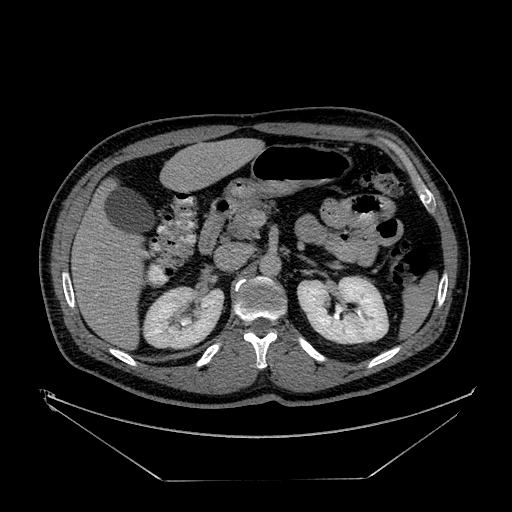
Picture 1: Contrast-enhanced CT, axial slice, soft-tissue window (W 400, L 90).
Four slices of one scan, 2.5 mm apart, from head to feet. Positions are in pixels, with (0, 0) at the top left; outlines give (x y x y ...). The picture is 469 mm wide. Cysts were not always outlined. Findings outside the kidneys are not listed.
| Finding | Details | Position |
|---|---|---|
| Right kidney | 8.4 cm in long axis | outline (202 285 223 291 223 308 209 334 196 345 181 349 158 348 146 341 143 336 143 321 150 305 162 292 179 286 192 288) |
| Left kidney | 9.2 cm in long axis | outline (347 276 367 279 377 288 385 306 389 324 386 333 376 341 352 344 327 340 314 331 301 309 296 292 299 283 312 279 337 283) |
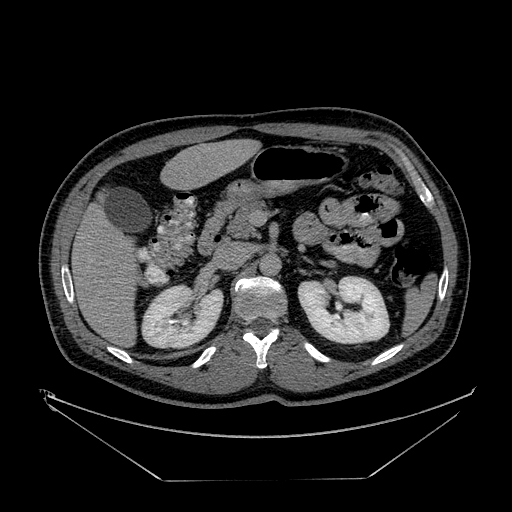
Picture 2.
| Finding | Details | Position |
|---|---|---|
| Right kidney | 8.4 × 5.8 cm | outline (180 284 189 287 197 284 218 288 222 291 223 304 219 318 201 341 177 349 158 348 144 340 141 329 143 314 152 298 165 288) |
| Left kidney | 9.2 × 6.7 cm | outline (347 276 366 278 381 293 389 320 388 331 375 341 344 344 327 339 314 331 301 307 297 293 300 283 329 280 337 283) |
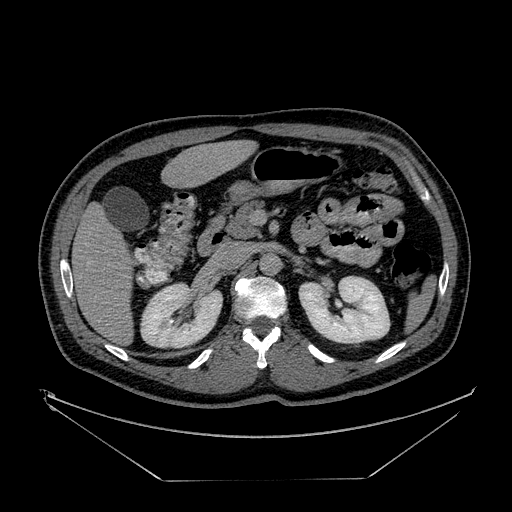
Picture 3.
| Finding | Details | Position |
|---|---|---|
| Right kidney | 8.4 × 6.0 cm | outline (175 283 185 283 189 287 199 284 221 292 223 300 214 327 201 340 180 348 161 348 143 341 140 331 143 311 152 295 163 287) |
| Left kidney | 9.2 cm in long axis | outline (350 275 366 278 381 292 390 327 384 336 373 341 347 344 329 340 310 324 298 295 300 285 312 281 331 281 336 285 341 278) |
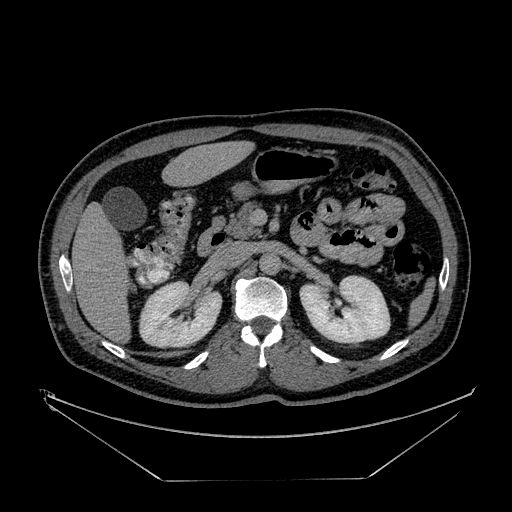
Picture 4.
| Finding | Details | Position |
|---|---|---|
| Right kidney | 8.3 × 6.1 cm | outline (181 280 189 285 197 283 219 292 222 301 213 327 191 345 162 348 147 344 140 336 138 321 147 298 159 287) |
| Left kidney | 9.0 × 6.6 cm | outline (350 275 368 278 377 284 384 297 390 316 390 327 384 336 372 340 354 343 332 341 320 334 310 323 301 304 301 287 307 283 331 281 337 285 342 278) |